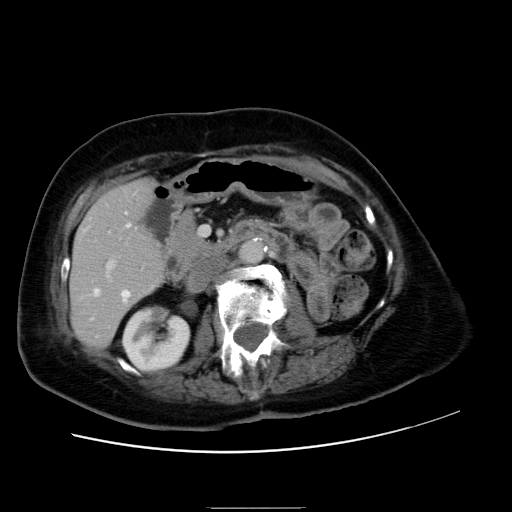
Picture 1: Axial slice of a contrast-enhanced CT (venous phase), soft-tissue window.
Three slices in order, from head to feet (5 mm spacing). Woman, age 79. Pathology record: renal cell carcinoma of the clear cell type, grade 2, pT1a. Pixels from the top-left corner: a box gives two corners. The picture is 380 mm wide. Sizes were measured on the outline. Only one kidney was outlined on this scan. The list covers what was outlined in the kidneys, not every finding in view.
- Right kidney: 5.2 cm in long axis; box x1=122 y1=305 x2=190 y2=371
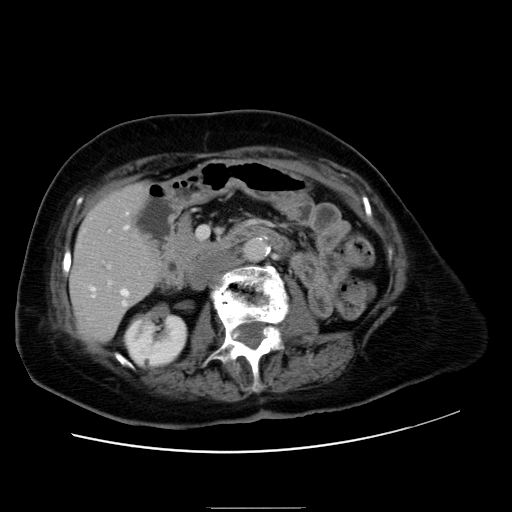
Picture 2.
| Finding | Details | Position |
|---|---|---|
| Right renal cyst | 0.6 cm in long axis | box x1=143 y1=359 x2=149 y2=366 |
| Right kidney | 4.9 cm in long axis | box x1=123 y1=310 x2=187 y2=367 |
| Region outlined for the tumor in the lower pole of the right kidney | – | box x1=153 y1=304 x2=168 y2=316 |
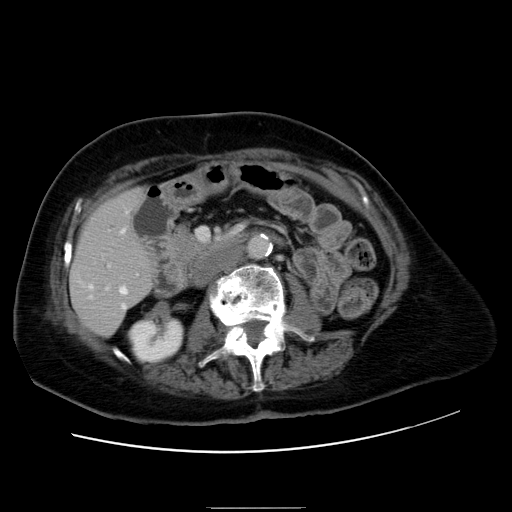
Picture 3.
| Finding | Details | Position |
|---|---|---|
| Right kidney | 4.4 × 3.7 cm | box x1=127 y1=314 x2=184 y2=363 |
| Region outlined for the tumor in the lower pole of the right kidney | – | box x1=153 y1=303 x2=169 y2=319 |